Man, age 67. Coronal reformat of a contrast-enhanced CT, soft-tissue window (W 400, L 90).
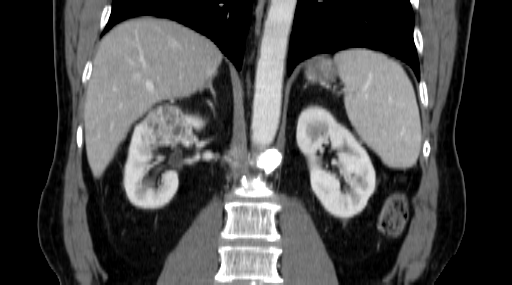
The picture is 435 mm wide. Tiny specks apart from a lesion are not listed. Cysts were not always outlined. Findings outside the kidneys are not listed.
FINDINGS:
1. The right kidney (part 1 of 2) is seen (7.3 × 4.7 cm).
2. Right kidney (part 2 of 2).
3. A tumor in the right kidney is seen (4.6 cm in long axis, about 125 HU).
4. The picture shows the left kidney.
IMPRESSION: Pathology of the tumor in the right kidney: clear cell renal cell carcinoma.